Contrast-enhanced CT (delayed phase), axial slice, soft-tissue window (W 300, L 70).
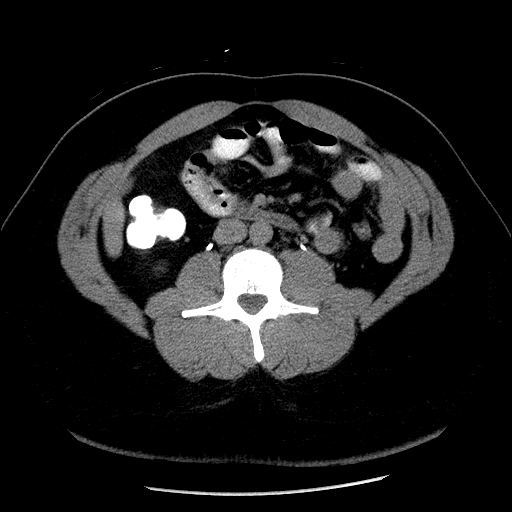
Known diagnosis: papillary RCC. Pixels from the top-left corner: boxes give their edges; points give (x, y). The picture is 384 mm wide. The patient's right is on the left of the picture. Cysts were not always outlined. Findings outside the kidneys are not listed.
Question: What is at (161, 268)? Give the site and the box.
Answer: Small part of the right kidney; box (left=158, top=267, right=161, bottom=268).